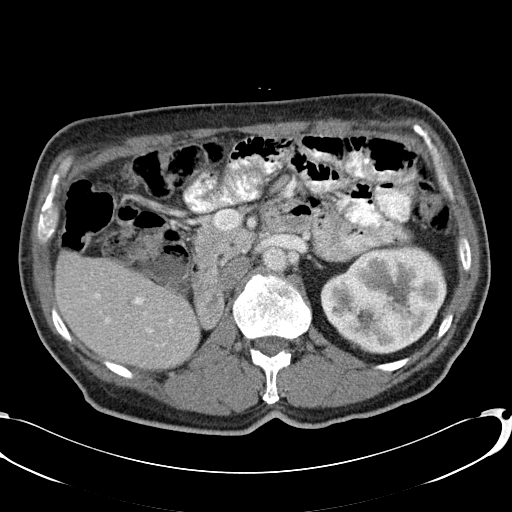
TECHNIQUE: Contrast-enhanced CT (venous phase), axial slice, soft-tissue window (W 350, L 50).
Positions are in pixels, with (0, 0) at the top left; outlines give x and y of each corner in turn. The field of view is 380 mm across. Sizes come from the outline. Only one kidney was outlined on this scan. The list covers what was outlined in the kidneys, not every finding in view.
FINDINGS: The left kidney is seen (9.4 × 7.6 cm); <outline>417 248 429 253 442 268 446 292 433 321 415 341 393 352 373 353 343 337 327 319 320 299 323 286 331 278 347 271 361 256 372 251</outline>.